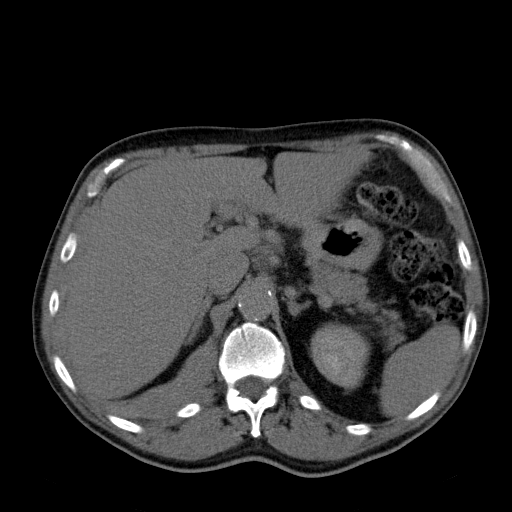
Contrast-enhanced CT (delayed phase), axial slice, soft-tissue window (W 400, L 90).
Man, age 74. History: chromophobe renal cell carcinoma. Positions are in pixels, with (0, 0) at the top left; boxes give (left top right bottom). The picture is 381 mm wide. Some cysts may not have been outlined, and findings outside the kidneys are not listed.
The picture shows the left kidney, 5.4 cm in long axis; box (309 322 371 390).